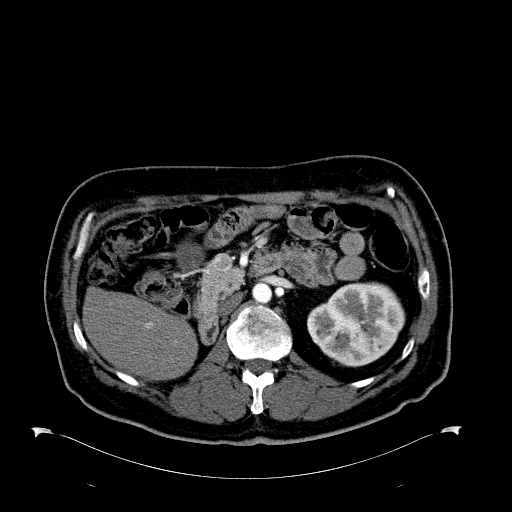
Contrast-enhanced CT (arterial phase), axial slice, soft-tissue window (W 300, L 70).
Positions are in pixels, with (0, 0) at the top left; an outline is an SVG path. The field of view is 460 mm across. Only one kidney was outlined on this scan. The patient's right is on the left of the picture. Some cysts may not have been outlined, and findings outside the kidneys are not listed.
- Left kidney: 90 mm in long axis; outline M373 281L386 285L396 293L405 316L404 323L391 348L375 361L360 366L344 365L321 351L312 340L306 324L307 316L311 309L325 302L333 292L348 284Z